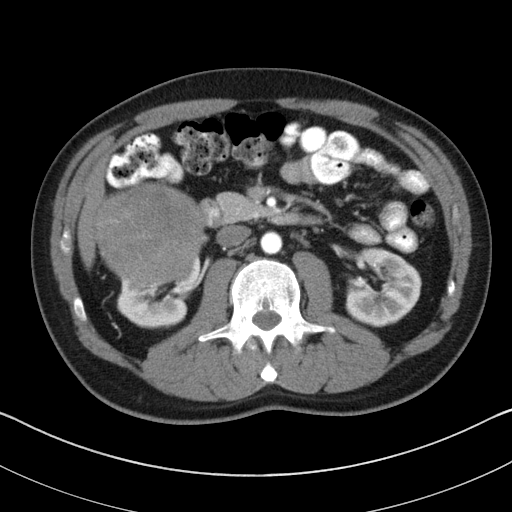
TECHNIQUE: Contrast-enhanced CT (arterial phase), axial slice, soft-tissue window (W 400, L 50).
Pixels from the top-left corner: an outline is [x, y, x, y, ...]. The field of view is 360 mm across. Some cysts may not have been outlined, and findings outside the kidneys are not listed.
FINDINGS:
1. Tumor in the right kidney: 80 mm in long axis, about 60 HU; outline [144, 183, 161, 183, 193, 199, 203, 214, 206, 240, 186, 276, 170, 282, 138, 286, 120, 278, 103, 260, 96, 237, 97, 212, 104, 200, 114, 193].
2. The picture shows the right kidney, outline [198, 258, 197, 284, 185, 300, 186, 315, 179, 322, 168, 326, 145, 327, 133, 323, 118, 310, 116, 303, 122, 285, 120, 279, 139, 287, 169, 283, 166, 290, 157, 295, 159, 300, 173, 287, 172, 282, 189, 273].
3. Left kidney: 57 mm in long axis, mean 110 HU; outline [369, 248, 380, 248, 401, 256, 416, 269, 420, 279, 419, 295, 411, 310, 398, 320, 378, 326, 352, 318, 346, 306, 348, 280, 351, 277, 361, 276, 372, 289, 381, 290, 385, 281, 381, 274, 367, 265, 360, 255].
IMPRESSION: The tumor in the right kidney proved to be chromophobe RCC.